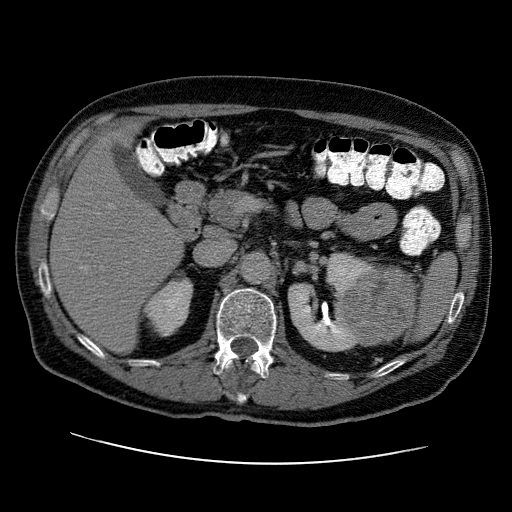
Picture 1: Axial slice of a contrast-enhanced CT (delayed phase), soft-tissue window.
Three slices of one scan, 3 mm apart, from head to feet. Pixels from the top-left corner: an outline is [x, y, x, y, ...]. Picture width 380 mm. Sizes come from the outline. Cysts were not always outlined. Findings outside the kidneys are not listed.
Right kidney: 47 × 32 mm; outline [187, 278, 193, 289, 187, 317, 173, 333, 161, 335, 151, 326, 144, 312, 144, 306, 155, 292, 171, 280, 181, 282]. Left kidney (part 1 of 2): 11 × 5 mm; outline [316, 268, 319, 268, 317, 279, 316, 281, 313, 281, 311, 278, 311, 273]. Left kidney (part 2 of 2): outline [333, 253, 347, 253, 371, 265, 341, 290, 334, 306, 341, 326, 352, 334, 357, 344, 344, 351, 324, 351, 313, 348, 303, 339, 293, 324, 288, 305, 288, 290, 294, 283, 313, 284, 319, 303, 324, 300, 327, 301, 331, 316, 333, 298, 326, 286, 325, 268, 321, 265]. The picture shows a left renal mass, 66 × 57 mm; outline [371, 266, 398, 266, 411, 275, 417, 286, 412, 323, 399, 338, 387, 344, 364, 346, 358, 344, 352, 334, 341, 326, 336, 315, 336, 302, 341, 291, 360, 272].
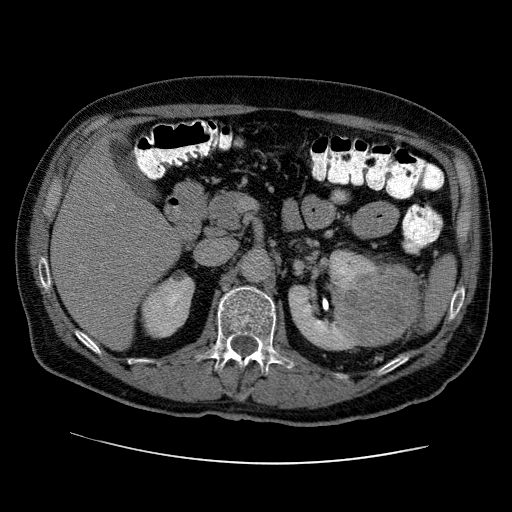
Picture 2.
The picture shows the right kidney, 53 × 35 mm; outline [187, 275, 194, 283, 194, 290, 184, 323, 167, 337, 152, 337, 144, 329, 141, 318, 144, 299, 171, 276, 180, 282]. The left kidney is seen; outline [346, 250, 362, 255, 373, 263, 369, 269, 357, 273, 341, 290, 335, 303, 335, 318, 340, 329, 357, 346, 348, 350, 326, 350, 309, 342, 292, 319, 288, 293, 295, 284, 308, 284, 313, 268, 332, 251]. Left renal mass: 70 × 57 mm; outline [374, 263, 404, 264, 416, 275, 419, 286, 417, 320, 402, 337, 389, 344, 376, 347, 357, 345, 341, 329, 336, 319, 336, 303, 341, 290, 357, 273, 369, 269].
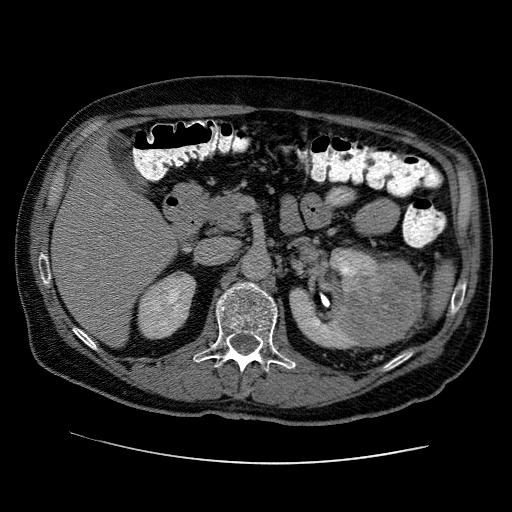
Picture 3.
The picture shows the right kidney, 58 × 38 mm; outline [175, 272, 176, 278, 181, 277, 183, 272, 192, 276, 195, 281, 195, 289, 188, 316, 183, 324, 168, 337, 151, 339, 144, 337, 137, 322, 138, 305, 141, 295, 151, 286]. The left kidney is seen; outline [335, 248, 361, 251, 374, 260, 371, 267, 357, 273, 346, 284, 337, 304, 339, 328, 356, 346, 346, 349, 322, 347, 308, 340, 298, 327, 289, 302, 290, 290, 299, 286, 307, 288, 308, 278, 314, 267, 323, 258, 328, 257]. Left renal mass: 73 × 58 mm; outline [400, 259, 407, 261, 418, 276, 422, 289, 420, 315, 404, 338, 383, 347, 368, 349, 357, 346, 341, 331, 338, 320, 338, 304, 346, 284, 358, 273, 371, 267, 375, 260, 380, 261].
The left renal mass proved to be renal cell carcinoma of the clear cell type.